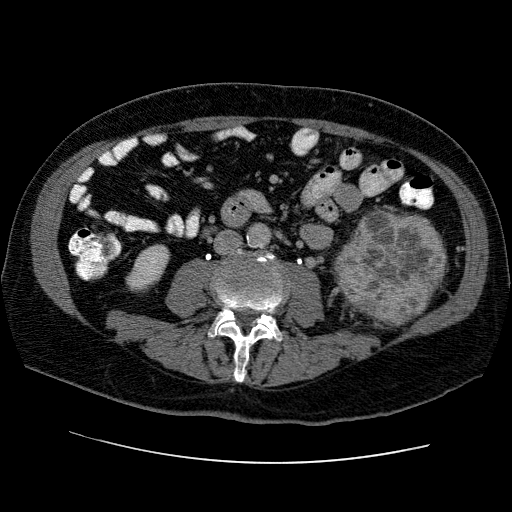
Axial slice of a delayed-phase CT, soft-tissue window.
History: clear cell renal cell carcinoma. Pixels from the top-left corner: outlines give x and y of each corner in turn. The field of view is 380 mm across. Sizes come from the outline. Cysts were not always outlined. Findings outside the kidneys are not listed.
[{"finding": "right kidney", "details": "41 × 23 mm", "outline": "<outline>155 245 164 246 169 253 169 257 160 279 146 289 137 291 131 290 126 283 126 278 138 255 142 251</outline>"}, {"finding": "tumor in the left kidney", "details": "88 × 85 mm", "outline": "<outline>375 209 422 215 440 234 446 253 442 281 420 314 399 325 387 324 349 304 336 282 333 268 336 256 362 217</outline>"}]